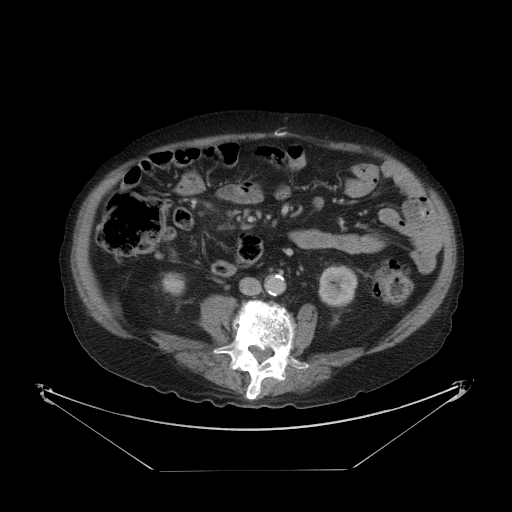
TECHNIQUE: Venous-phase CT, axial slice, soft-tissue window.
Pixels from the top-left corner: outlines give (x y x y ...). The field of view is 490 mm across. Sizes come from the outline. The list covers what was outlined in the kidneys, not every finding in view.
FINDINGS:
1. The right kidney is seen (25 × 24 mm); outline (172 272 182 275 184 280 184 288 181 294 175 296 162 290 162 279 165 274).
2. The left kidney is seen (42 mm in long axis); outline (328 267 347 267 353 270 356 276 356 288 353 298 345 306 330 306 321 301 318 293 321 274).